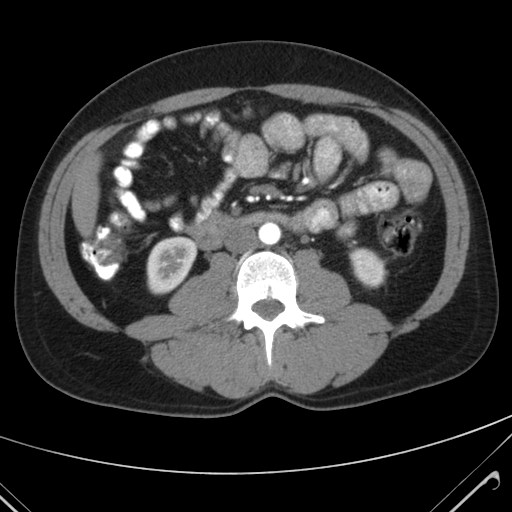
Picture 1: Axial slice of an arterial-phase CT, soft-tissue window (W 400, L 40), mean of 3 thin slices.
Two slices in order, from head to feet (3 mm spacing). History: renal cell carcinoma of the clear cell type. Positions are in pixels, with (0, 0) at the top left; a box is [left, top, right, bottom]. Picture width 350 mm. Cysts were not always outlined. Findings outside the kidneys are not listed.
FINDINGS:
1. Right kidney: 46 mm in long axis; box [147, 236, 196, 293].
2. The left kidney is seen (30 × 21 mm); box [350, 248, 384, 286].
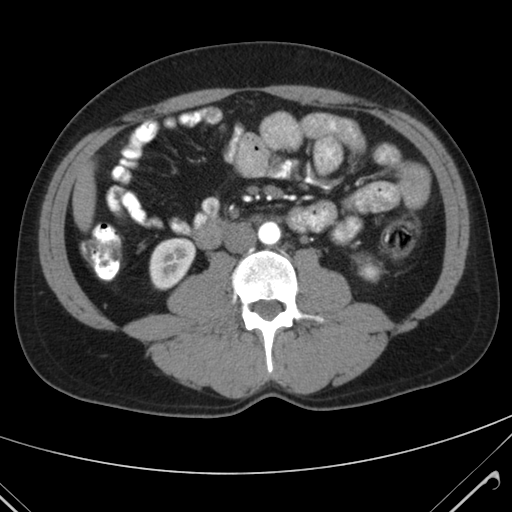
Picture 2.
FINDINGS:
1. Right kidney: 40 × 28 mm; box [149, 238, 195, 289].
2. The left kidney is seen (19 mm in long axis); box [357, 258, 380, 281].